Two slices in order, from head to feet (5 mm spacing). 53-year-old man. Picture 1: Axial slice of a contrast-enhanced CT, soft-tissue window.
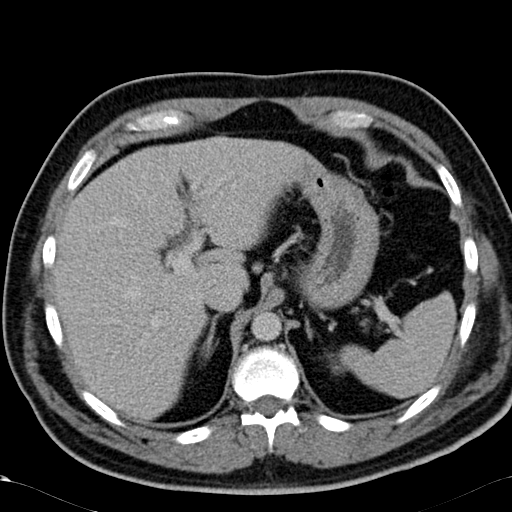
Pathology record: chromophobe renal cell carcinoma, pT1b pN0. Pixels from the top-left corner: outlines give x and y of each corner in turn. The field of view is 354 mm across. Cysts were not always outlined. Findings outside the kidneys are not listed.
FINDINGS: The edge of the tumor in the upper pole of the left kidney is seen (1.6 × 1.0 cm); <outline>328 354 332 354 340 359 345 367 345 371 336 374 332 372 330 366</outline>.
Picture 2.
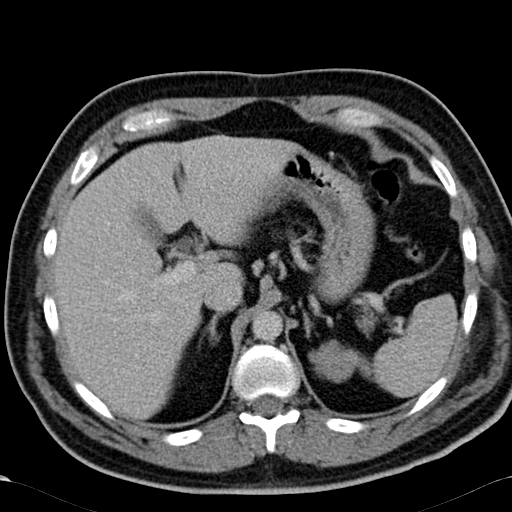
FINDINGS: A tumor in the upper pole of the left kidney is seen (3.5 × 3.0 cm); <outline>333 339 342 346 355 350 358 356 355 370 348 379 341 382 334 382 318 375 308 357 310 350 318 348 322 344</outline>.